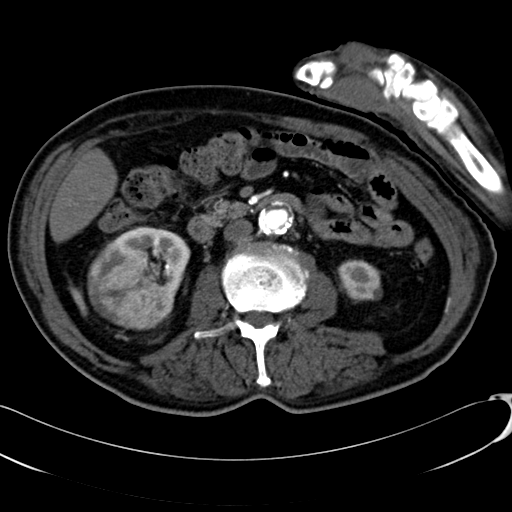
Picture 1: Contrast-enhanced CT (arterial phase), axial slice, soft-tissue window (W 450, L 110).
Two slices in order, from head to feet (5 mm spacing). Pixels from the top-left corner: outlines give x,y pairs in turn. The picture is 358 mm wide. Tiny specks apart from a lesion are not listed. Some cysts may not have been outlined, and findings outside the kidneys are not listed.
The picture shows a mass in the right kidney, 6.6 cm in long axis, about 100 HU; outline (107,245,123,253,136,253,143,258,159,288,154,308,157,318,153,326,145,329,127,328,108,320,94,309,88,293,88,273,96,256). Right kidney: outline (138,226,163,228,173,232,185,240,190,250,171,313,166,319,153,327,158,319,155,308,160,289,154,282,144,258,136,252,123,252,107,244,121,233). The picture shows the left kidney, 3.4 cm in long axis, mean 115 HU; outline (348,260,362,260,378,269,381,286,373,290,373,300,354,303,344,293,340,286,337,271,343,262).
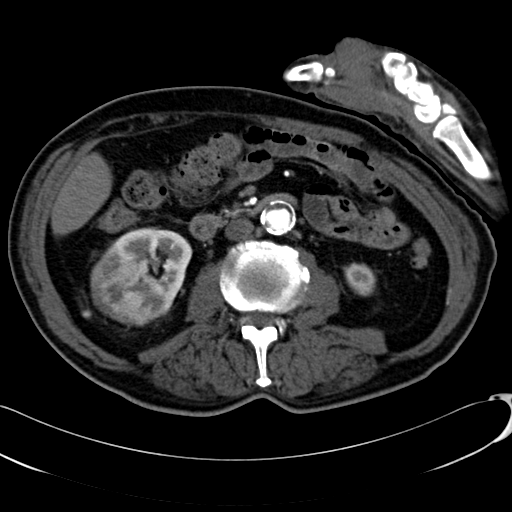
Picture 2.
Edge of the mass in the right kidney: 5.6 cm in long axis; outline (114,253,122,262,133,263,152,293,146,300,149,315,143,324,122,323,94,305,90,277,92,268,104,254). The picture shows the right kidney, outline (153,227,176,232,189,241,192,250,185,278,170,310,159,318,139,325,150,316,147,300,152,293,150,287,134,263,122,261,114,252,102,255,117,237,135,228). The picture shows the left kidney, 2.8 × 2.0 cm, averaging 115 HU; outline (352,263,359,263,369,266,375,276,375,285,373,293,366,296,355,294,346,283,343,272,343,266).
Tissue diagnosis of the mass in the right kidney: clear cell RCC.